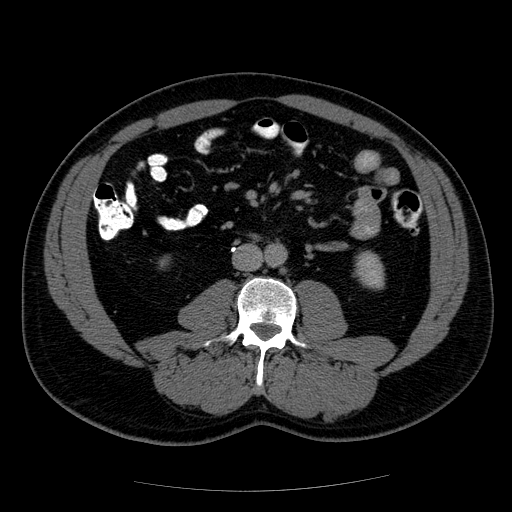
TECHNIQUE: Axial slice of a delayed-phase CT, soft-tissue window (W 450, L 110).
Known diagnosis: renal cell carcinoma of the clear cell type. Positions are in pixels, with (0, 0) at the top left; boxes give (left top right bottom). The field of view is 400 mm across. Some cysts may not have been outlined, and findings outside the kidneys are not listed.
FINDINGS:
1. Right kidney: 1.4 × 1.0 cm, mean 30 HU; box (157 254 171 270).
2. Left kidney: 3.5 cm in long axis, mean 110 HU; box (352 250 385 290).